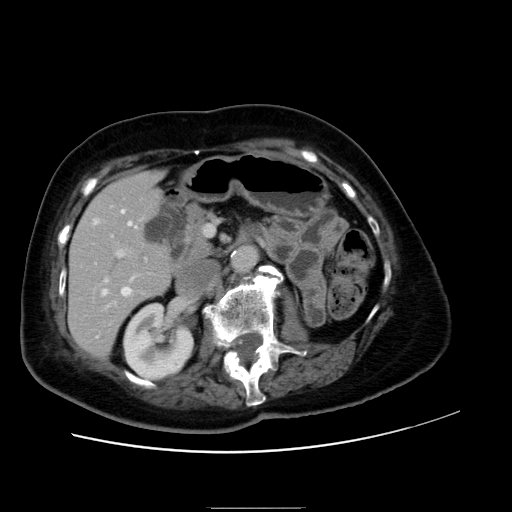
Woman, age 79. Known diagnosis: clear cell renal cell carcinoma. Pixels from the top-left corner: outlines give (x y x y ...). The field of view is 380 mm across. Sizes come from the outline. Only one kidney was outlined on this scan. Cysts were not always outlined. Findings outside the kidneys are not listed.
The picture shows the right kidney, 5.8 × 5.3 cm; outline (156 302 183 317 190 327 193 346 181 370 159 379 152 379 137 374 127 364 122 343 125 328 132 316 143 306).
Contrast-enhanced CT (venous phase), axial slice, soft-tissue window.